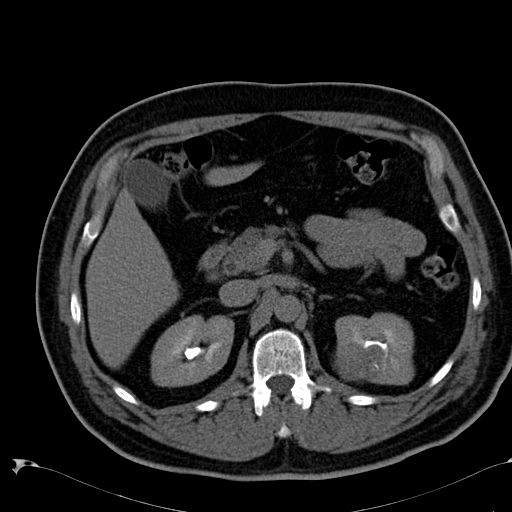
Picture 1: Delayed-phase CT, axial slice, soft-tissue window.
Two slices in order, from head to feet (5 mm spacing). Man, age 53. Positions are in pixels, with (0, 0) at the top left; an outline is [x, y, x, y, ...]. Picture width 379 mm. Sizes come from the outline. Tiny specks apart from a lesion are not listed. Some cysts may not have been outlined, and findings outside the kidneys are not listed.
Right kidney: 74 × 48 mm; outline [195, 314, 202, 315, 205, 320, 214, 315, 223, 315, 233, 320, 234, 330, 230, 352, 226, 362, 218, 371, 202, 381, 187, 385, 169, 387, 157, 385, 151, 376, 151, 355, 155, 343, 167, 327, 184, 317]. The picture shows a mass in the upper pole of the left kidney, 40 × 30 mm; outline [351, 342, 362, 344, 365, 348, 376, 345, 384, 355, 379, 377, 373, 381, 343, 380, 332, 366, 337, 348]. The picture shows the left kidney, outline [378, 312, 393, 313, 406, 320, 413, 337, 411, 379, 400, 385, 372, 382, 382, 372, 384, 353, 376, 344, 365, 347, 355, 341, 345, 343, 336, 350, 335, 320, 348, 315, 368, 318].
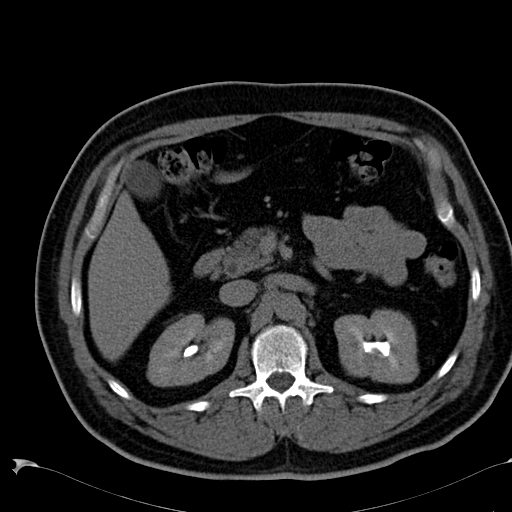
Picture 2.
The picture shows the right kidney, 76 mm in long axis; outline [195, 312, 203, 314, 207, 323, 219, 317, 233, 321, 234, 337, 225, 364, 219, 370, 197, 382, 186, 385, 157, 386, 148, 379, 147, 370, 153, 344, 164, 328, 178, 317]. The outer part of the mass in the upper pole of the left kidney is seen (23 × 12 mm); outline [354, 355, 368, 357, 373, 362, 371, 364, 361, 363, 350, 374, 345, 370, 342, 363, 343, 360]. The picture shows the left kidney, 74 mm in long axis; outline [383, 308, 404, 314, 413, 325, 415, 333, 418, 368, 416, 376, 410, 382, 389, 383, 373, 380, 369, 376, 353, 375, 360, 363, 371, 365, 373, 362, 368, 356, 355, 354, 340, 363, 333, 328, 334, 321, 340, 316, 349, 314, 369, 317, 375, 309].
The mass in the upper pole of the left kidney proved to be chromophobe renal cell carcinoma.